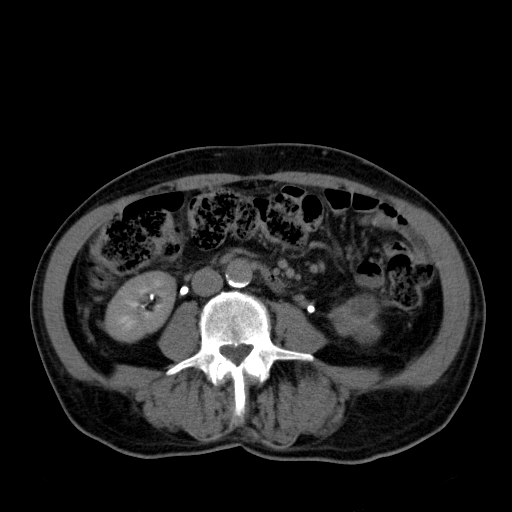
Contrast-enhanced CT (delayed phase), axial slice, soft-tissue window (W 400, L 90).
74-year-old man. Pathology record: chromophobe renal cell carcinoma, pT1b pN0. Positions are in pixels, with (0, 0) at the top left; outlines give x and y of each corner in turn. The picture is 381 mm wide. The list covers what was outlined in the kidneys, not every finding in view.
The right kidney is seen (6.5 × 4.3 cm, about 85 HU); <outline>152 270 172 275 175 279 176 294 171 311 162 327 131 343 120 342 106 333 104 320 108 303 126 280</outline>. The picture shows a mass in the left kidney, 4.2 × 3.7 cm, about 30 HU; <outline>363 292 375 295 380 306 377 320 381 333 374 343 362 345 352 336 339 335 328 315 336 304</outline>.